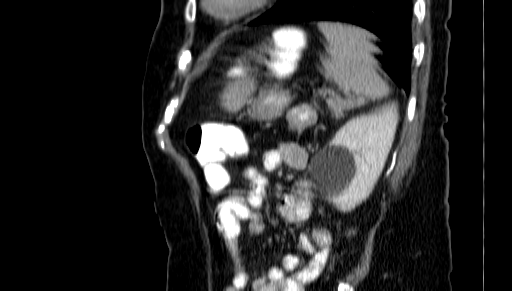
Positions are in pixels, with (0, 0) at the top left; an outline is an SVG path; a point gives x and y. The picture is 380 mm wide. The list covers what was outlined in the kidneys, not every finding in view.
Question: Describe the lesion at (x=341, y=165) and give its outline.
Answer: Cyst in the left kidney, 4.2 × 3.4 cm; outline M328 143L333 146H345L353 154L355 175L341 195L321 197L310 175L311 160L316 152Z.
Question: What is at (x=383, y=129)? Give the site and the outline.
Answer: Left kidney; outline M385 103H395L397 122L382 171L366 199L349 211H343L327 198L341 195L356 175V162L349 148L329 142L353 117Z.
Sagittal reformat of a contrast-enhanced CT (delayed phase), soft-tissue window.